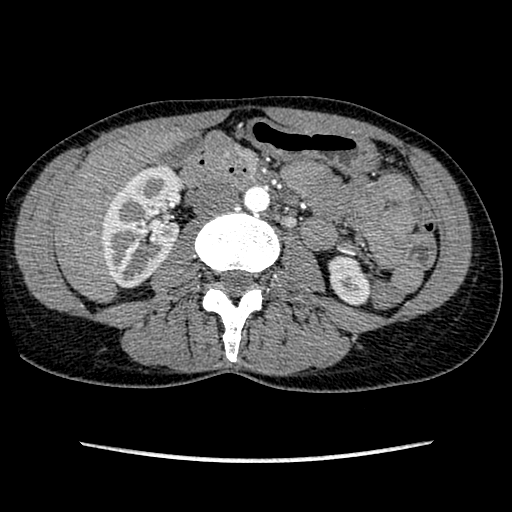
Axial slice of an arterial-phase CT, soft-tissue window (W 350, L 50).
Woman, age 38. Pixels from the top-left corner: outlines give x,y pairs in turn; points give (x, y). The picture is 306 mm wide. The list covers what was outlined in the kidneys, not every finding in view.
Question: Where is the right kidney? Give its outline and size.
Answer: Outline (166,164,175,171,182,182,180,202,172,212,178,226,176,240,166,259,147,279,132,288,123,288,110,276,105,264,100,241,104,213,114,193,134,173,147,167), 79 × 46 mm.
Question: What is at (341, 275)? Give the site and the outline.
Answer: Left kidney, 33 × 21 mm, about 135 HU; outline (340,256,353,258,357,261,361,270,367,277,369,285,369,293,364,303,350,304,336,294,330,281,329,264,332,258).